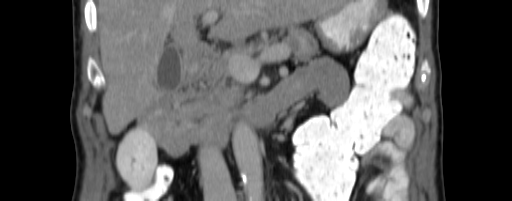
Contrast-enhanced CT, coronal reformat, soft-tissue window (W 450, L 110).
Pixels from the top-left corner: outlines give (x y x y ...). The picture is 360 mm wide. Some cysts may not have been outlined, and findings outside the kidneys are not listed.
- Right kidney: 4.5 × 3.1 cm, about 205 HU; outline (133 126 140 126 153 136 158 153 158 163 153 178 148 185 140 189 127 187 115 167 117 143 124 132)